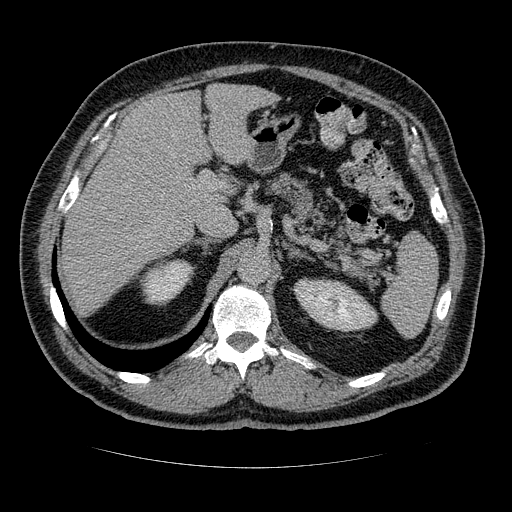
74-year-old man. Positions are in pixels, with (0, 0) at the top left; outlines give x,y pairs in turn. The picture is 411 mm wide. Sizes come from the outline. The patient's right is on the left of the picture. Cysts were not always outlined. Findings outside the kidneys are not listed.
- Edge of the mass in the upper pole of the right kidney: 1.5 × 1.0 cm; outline (160,261,168,262,168,265,163,273,155,273,152,270,153,265)
- Right kidney: 4.8 × 3.1 cm, mean 105 HU; outline (177,259,184,260,192,265,192,277,175,297,161,305,151,304,145,302,140,280,150,268,155,274,163,274,169,261)
- Left kidney: 7.3 cm in long axis, about 110 HU; outline (302,278,323,278,343,282,362,295,375,308,377,319,370,327,344,332,329,329,306,314,295,296,293,286)
Axial slice of a contrast-enhanced CT (delayed phase), soft-tissue window (W 350, L 50).